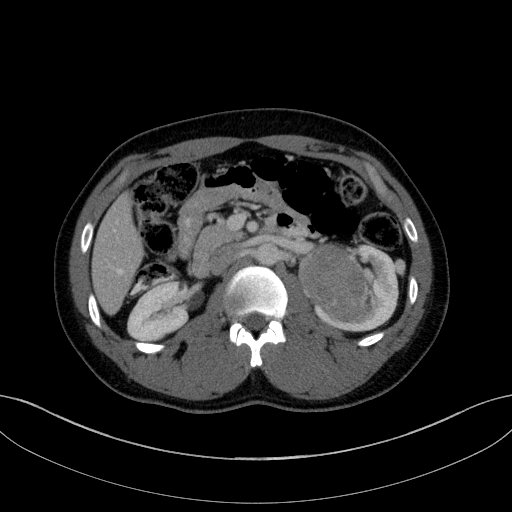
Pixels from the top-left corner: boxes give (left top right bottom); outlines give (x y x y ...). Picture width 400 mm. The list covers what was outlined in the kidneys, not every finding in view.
FINDINGS:
1. Right kidney: 59 × 38 mm, mean 175 HU; outline (179 281 180 291 186 284 189 295 184 301 187 312 185 323 153 341 139 340 129 335 128 319 142 294 166 282).
2. The picture shows a cyst in the right kidney, 8 × 5 mm; box (178 282 184 290).
3. Mass in the left kidney: 64 mm in long axis, averaging 85 HU; outline (332 243 346 248 362 269 366 284 361 313 351 320 331 315 304 293 298 274 300 260 319 245).
4. The picture shows the left kidney, outline (361 244 370 245 388 253 394 262 398 296 393 314 385 323 364 331 345 330 326 323 317 316 314 304 331 315 347 321 354 319 362 312 367 292 366 277 347 248).
IMPRESSION: Pathology of the mass in the left kidney: chromophobe renal cell carcinoma.
Contrast-enhanced CT (venous phase), axial slice, soft-tissue window (W 450, L 110), mean of 3 thin slices.